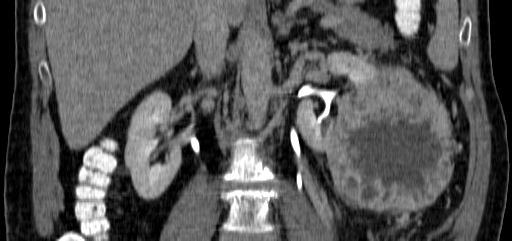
TECHNIQUE: Coronal reformat of a delayed-phase CT, soft-tissue window (W 450, L 110).
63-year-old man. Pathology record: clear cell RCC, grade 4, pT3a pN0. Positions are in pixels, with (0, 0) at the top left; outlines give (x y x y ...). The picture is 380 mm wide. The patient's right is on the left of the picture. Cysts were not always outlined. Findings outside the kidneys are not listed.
FINDINGS:
1. The picture shows the right kidney, 8.2 cm in long axis; outline (154 91 162 91 170 97 174 111 173 134 180 140 181 161 164 192 158 197 146 199 138 195 125 165 124 150 131 117 136 106).
2. The left kidney (part 1 of 2) is seen (5.0 cm in long axis); outline (311 85 320 89 338 89 339 96 330 105 332 118 323 136 323 151 315 151 306 144 295 123 299 99).
3. Left kidney (part 2 of 2): 4.6 × 3.2 cm; outline (334 51 348 51 364 57 374 67 370 78 345 92 342 87 347 81 344 76 330 79 325 84 314 81 320 63 326 55).
4. A mass in the left kidney is seen (11.4 cm in long axis); outline (374 65 378 67 400 65 405 67 421 84 434 89 438 93 449 113 456 143 451 158 452 175 445 189 435 202 422 210 391 214 366 208 355 209 334 191 324 151 324 136 332 119 338 114 336 99 370 78 374 74).